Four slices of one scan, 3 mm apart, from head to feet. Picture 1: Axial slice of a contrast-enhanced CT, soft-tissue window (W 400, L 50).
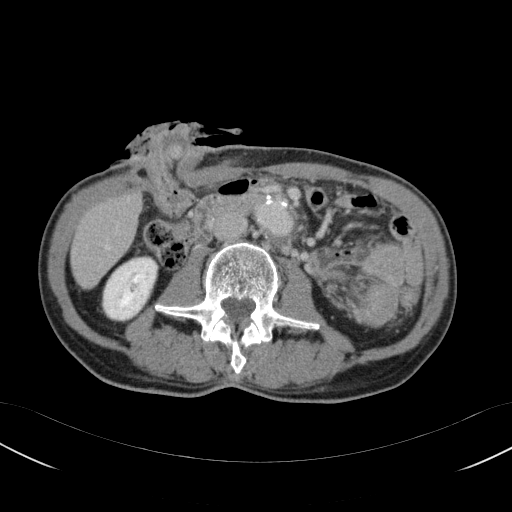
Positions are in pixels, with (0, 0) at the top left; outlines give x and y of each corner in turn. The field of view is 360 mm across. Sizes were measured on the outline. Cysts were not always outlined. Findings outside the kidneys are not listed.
- Right kidney: 53 × 32 mm, mean 170 HU; <outline>134 257 153 258 158 266 156 281 139 313 124 321 106 317 101 306 102 291 113 271</outline>
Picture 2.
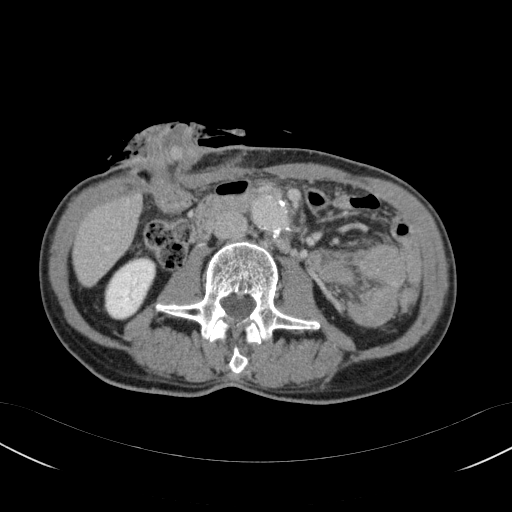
- Right kidney: 50 × 29 mm, about 170 HU; <outline>134 258 149 258 155 263 156 272 142 304 135 314 125 319 110 317 104 307 104 291 110 277 128 261</outline>
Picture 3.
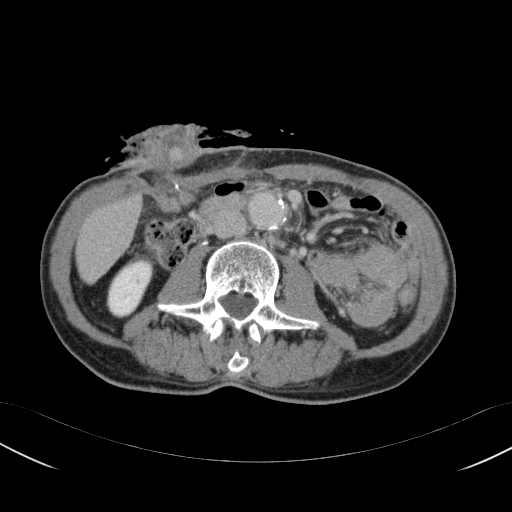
- Right kidney: 46 mm in long axis, mean 165 HU; <outline>148 261 153 267 153 273 138 306 127 316 113 316 107 304 108 290 113 276 129 262</outline>
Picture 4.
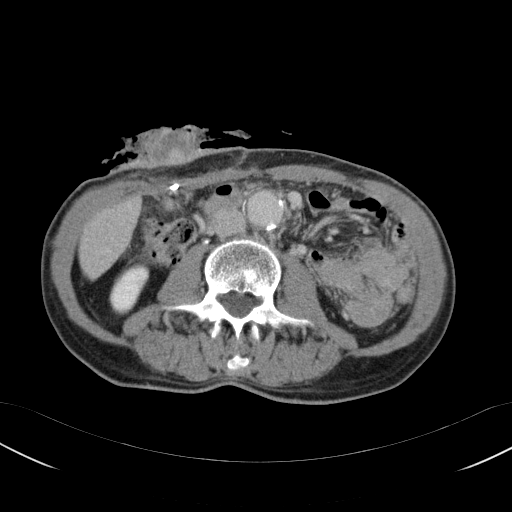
- Right kidney: 40 × 21 mm, about 150 HU; <outline>134 264 143 264 148 269 148 277 137 301 127 313 116 313 110 302 110 293 115 279 120 273</outline>